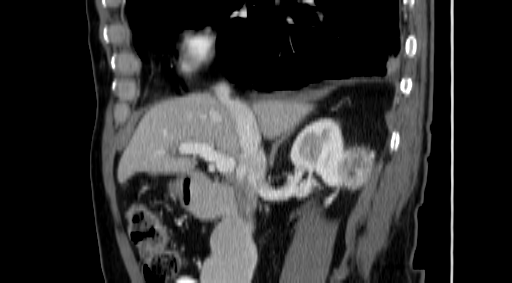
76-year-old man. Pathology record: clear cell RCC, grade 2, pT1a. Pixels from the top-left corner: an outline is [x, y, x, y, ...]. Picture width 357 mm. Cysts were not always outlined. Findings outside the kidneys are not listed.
FINDINGS:
1. The right kidney is seen (4.9 cm in long axis); outline [318, 118, 333, 118, 339, 122, 346, 147, 336, 168, 337, 185, 326, 185, 317, 176, 299, 170, 291, 163, 289, 157, 298, 133, 304, 126].
2. Right renal mass: 3.4 × 2.6 cm; outline [349, 147, 368, 147, 374, 151, 375, 155, 374, 166, 370, 177, 357, 189, 344, 188, 339, 184, 337, 168, 344, 151].
Sagittal reformat of a contrast-enhanced CT, soft-tissue window (W 450, L 110).